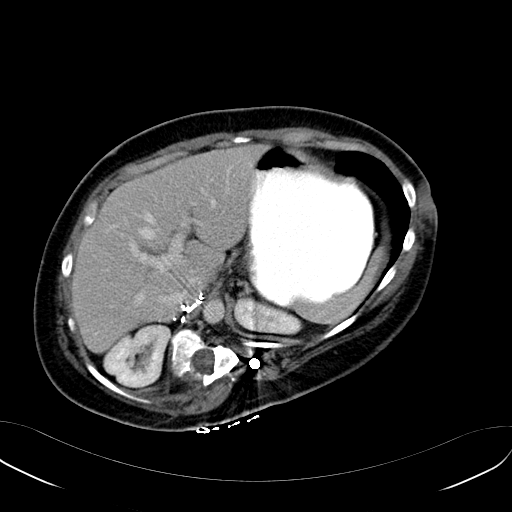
Picture 1: Contrast-enhanced CT (venous phase), axial slice, soft-tissue window (W 400, L 90).
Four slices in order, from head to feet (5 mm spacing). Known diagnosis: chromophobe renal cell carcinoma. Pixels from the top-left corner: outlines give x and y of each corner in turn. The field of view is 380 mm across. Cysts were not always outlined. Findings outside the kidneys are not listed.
[{"finding": "right kidney", "details": "57 mm in long axis", "outline": "<outline>148 325 167 326 170 334 160 375 154 382 144 386 130 387 119 384 104 369 104 355 124 336 132 336</outline>"}, {"finding": "left kidney", "details": "50 × 22 mm", "outline": "<outline>250 298 293 316 298 326 291 332 249 329 235 318 237 300</outline>"}]
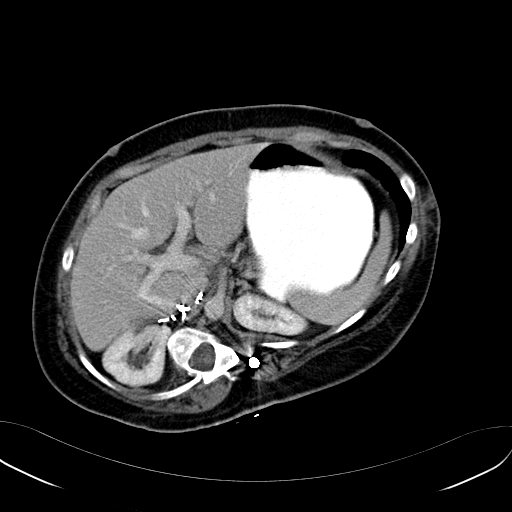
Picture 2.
[{"finding": "right kidney", "details": "57 × 45 mm", "outline": "<outline>153 324 167 326 169 332 165 343 164 366 158 380 143 385 129 385 115 380 102 365 103 353 123 331 128 330 137 334</outline>"}, {"finding": "outer part of the mass in the right kidney", "details": "16 × 12 mm", "outline": "<outline>133 317 139 317 147 320 147 325 141 331 134 333 128 329 129 321</outline>"}, {"finding": "left kidney", "details": "56 × 26 mm", "outline": "<outline>246 293 257 294 298 314 305 321 305 327 291 334 250 329 236 320 233 313 235 300</outline>"}]
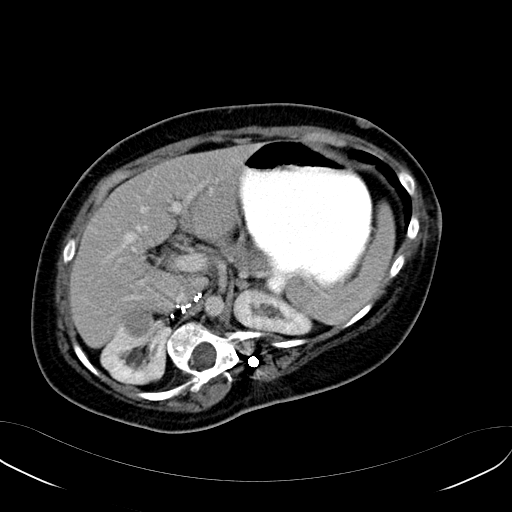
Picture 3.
[{"finding": "right kidney", "details": "57 × 48 mm", "outline": "<outline>154 322 168 328 164 371 157 380 144 384 125 383 112 377 102 366 101 353 120 326 135 339 147 334</outline>"}, {"finding": "mass in the right kidney", "details": "24 mm in long axis", "outline": "<outline>133 309 139 309 148 311 152 315 153 318 153 323 149 331 147 334 137 338 131 337 125 332 121 322 121 318 123 313</outline>"}, {"finding": "left kidney", "details": "60 × 29 mm", "outline": "<outline>246 290 260 290 302 313 310 320 310 327 298 334 251 328 235 317 234 301</outline>"}]
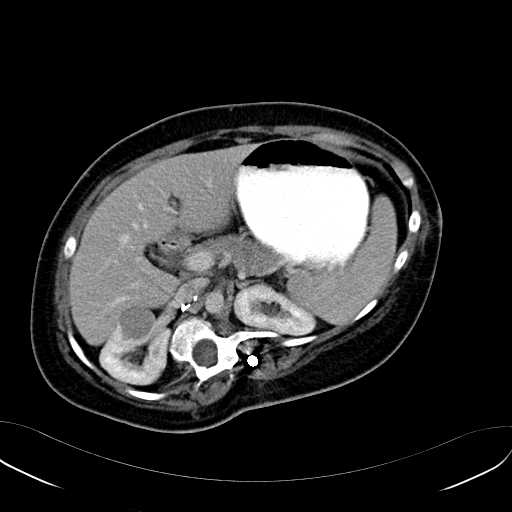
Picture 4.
[{"finding": "right kidney", "details": "56 mm in long axis", "outline": "<outline>156 321 164 326 168 333 166 364 154 382 141 385 123 382 101 367 100 352 117 324 123 338 133 341 147 338</outline>"}, {"finding": "mass in the right kidney", "details": "29 × 27 mm", "outline": "<outline>138 306 147 308 154 314 154 325 146 338 133 340 123 337 118 323 118 318 120 312 128 307</outline>"}, {"finding": "left kidney", "details": "63 mm in long axis", "outline": "<outline>267 285 309 312 314 319 314 326 308 332 295 335 249 325 235 314 235 296 238 291 251 286</outline>"}]